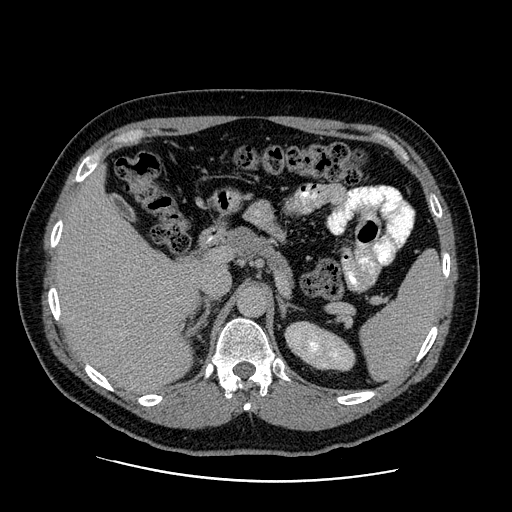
Picture 1: Axial slice of a delayed-phase CT, soft-tissue window (W 360, L 60).
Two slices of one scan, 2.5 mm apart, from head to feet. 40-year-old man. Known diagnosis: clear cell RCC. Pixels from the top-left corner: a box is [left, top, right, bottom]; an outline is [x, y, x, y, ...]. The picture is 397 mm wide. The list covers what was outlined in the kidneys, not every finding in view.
Left kidney: 60 × 31 mm, about 125 HU; outline [297, 321, 308, 321, 337, 335, 352, 349, 355, 355, 354, 364, 345, 370, 312, 367, 288, 348, 284, 336, 286, 327].
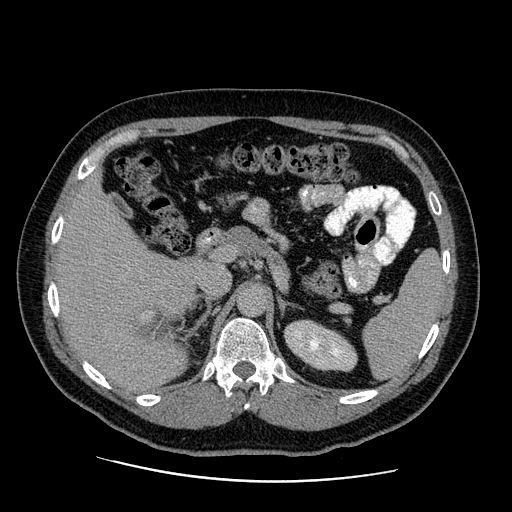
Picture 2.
Outer part of the region outlined for the mass in the right kidney: box [139, 325, 145, 328]. Right kidney: 17 × 12 mm, about 105 HU; outline [149, 309, 155, 311, 156, 315, 153, 321, 148, 324, 139, 324, 137, 323, 136, 317, 141, 311]. The left kidney is seen (63 mm in long axis, about 125 HU); outline [307, 319, 339, 333, 353, 346, 357, 355, 356, 364, 346, 371, 311, 367, 287, 347, 283, 335, 285, 327, 293, 321].